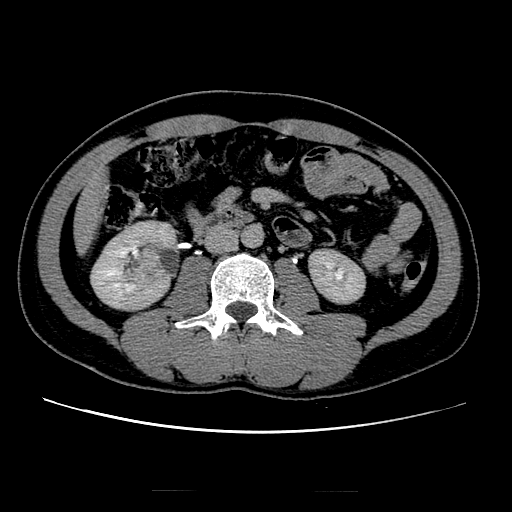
Picture 1: Axial slice of a delayed-phase CT, soft-tissue window (W 300, L 70).
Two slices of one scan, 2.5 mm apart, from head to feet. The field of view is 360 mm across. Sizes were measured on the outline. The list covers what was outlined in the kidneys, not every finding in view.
- Right kidney: about 115 HU
- Right renal mass: 3.6 cm in long axis, about 70 HU
- Left kidney: 4.7 cm in long axis, averaging 115 HU
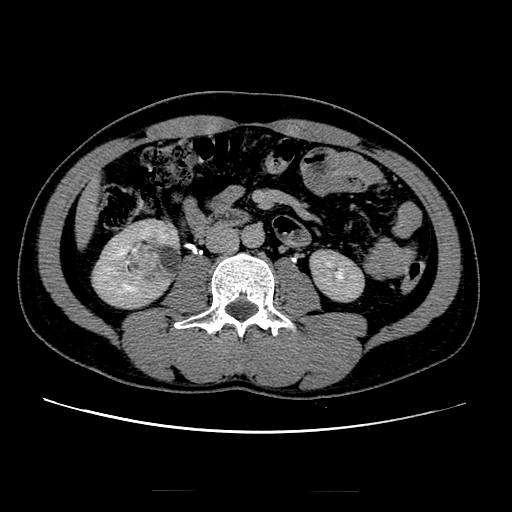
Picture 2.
- Right kidney: mean 115 HU
- Right renal mass: 3.7 × 3.2 cm, averaging 65 HU
- Left kidney: 4.6 × 3.1 cm, about 110 HU
Tissue diagnosis of the right renal mass: renal cell carcinoma of the clear cell type.